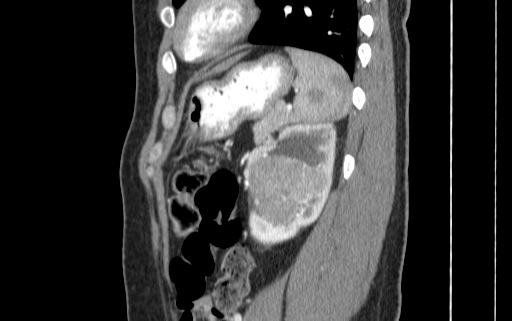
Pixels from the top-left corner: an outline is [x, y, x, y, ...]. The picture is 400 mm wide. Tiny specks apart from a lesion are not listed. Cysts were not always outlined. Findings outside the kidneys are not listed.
The picture shows a tumor in the left kidney, 61 × 56 mm; outline [273, 153, 295, 157, 323, 174, 322, 191, 302, 203, 296, 218, 286, 225, 274, 225, 257, 214, 249, 198, 248, 170, 252, 161, 258, 157]. The picture shows the left kidney, outline [333, 123, 336, 130, 332, 178, 320, 214, 312, 223, 300, 229, 295, 237, 285, 241, 265, 245, 252, 237, 249, 224, 252, 203, 257, 214, 266, 222, 274, 226, 286, 225, 296, 219, 302, 203, 322, 191, 324, 175, 299, 159, 302, 159, 305, 155, 305, 143, 299, 137, 283, 139, 278, 143, 278, 152, 258, 156, 253, 160, 255, 155, 269, 142, 275, 140, 280, 131, 290, 125].
The tumor in the left kidney proved to be chromophobe renal cell carcinoma.
Arterial-phase CT, sagittal reformat, soft-tissue window.